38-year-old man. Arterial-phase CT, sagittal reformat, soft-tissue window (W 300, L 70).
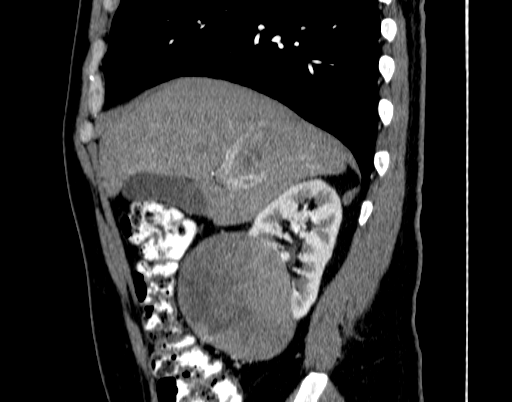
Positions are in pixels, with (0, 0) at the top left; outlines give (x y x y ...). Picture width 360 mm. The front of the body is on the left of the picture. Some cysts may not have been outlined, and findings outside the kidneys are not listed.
FINDINGS:
1. Mass in the right kidney: 97 × 81 mm, mean 55 HU; outline (222 230 227 233 245 232 265 241 279 254 288 271 294 329 283 351 267 360 242 363 212 345 204 343 194 333 180 309 178 281 184 259 200 241).
2. The right kidney is seen; outline (318 178 335 190 341 206 341 220 331 257 322 271 316 299 308 313 296 320 292 315 292 286 285 263 266 241 247 232 259 212 290 186).
IMPRESSION: Pathology of the mass in the right kidney: chromophobe RCC.